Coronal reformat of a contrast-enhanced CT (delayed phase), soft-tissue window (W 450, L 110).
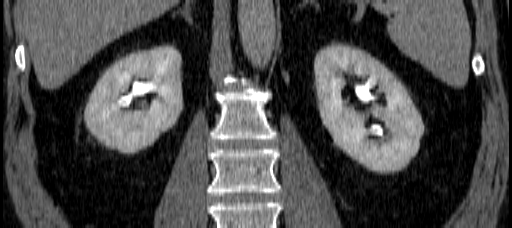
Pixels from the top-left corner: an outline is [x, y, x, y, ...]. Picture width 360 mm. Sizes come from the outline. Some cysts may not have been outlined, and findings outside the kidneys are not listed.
FINDINGS:
1. The right kidney is seen (87 × 64 mm); outline [163, 43, 170, 43, 179, 50, 181, 58, 182, 108, 176, 124, 159, 136, 152, 145, 130, 156, 100, 145, 85, 127, 83, 111, 87, 96, 101, 71, 118, 57, 132, 50, 147, 50].
2. The picture shows the left kidney, 103 × 64 mm; outline [329, 43, 348, 43, 357, 46, 382, 61, 405, 86, 425, 129, 417, 153, 402, 170, 391, 174, 375, 173, 356, 162, 334, 144, 331, 136, 322, 123, 314, 87, 314, 61, 316, 53, 322, 47].